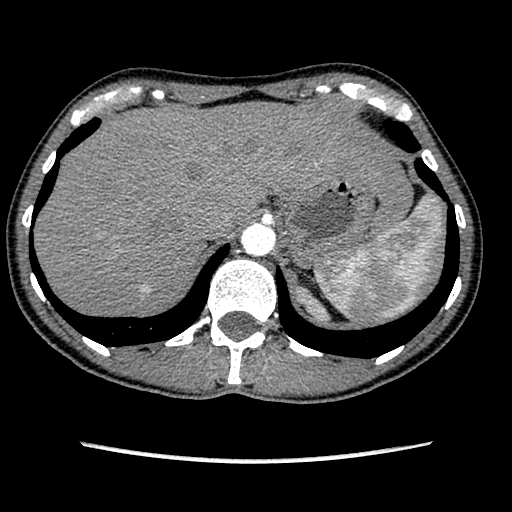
Picture 1: Contrast-enhanced CT (arterial phase), axial slice, soft-tissue window (W 350, L 50).
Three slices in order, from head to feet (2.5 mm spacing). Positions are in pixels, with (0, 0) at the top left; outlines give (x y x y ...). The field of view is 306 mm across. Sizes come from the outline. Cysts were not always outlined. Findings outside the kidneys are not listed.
[{"finding": "left kidney", "outline": "(295 287 305 287 324 306 329 316 329 325 322 325 316 323 311 319 303 306 296 303 292 295 292 290)"}]
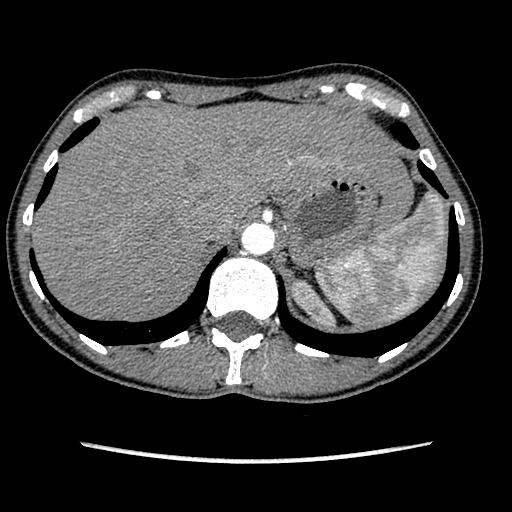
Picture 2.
[{"finding": "left kidney", "outline": "(299 280 308 283 333 316 334 329 329 330 320 328 314 324 300 306 296 305 290 292 292 283)"}]
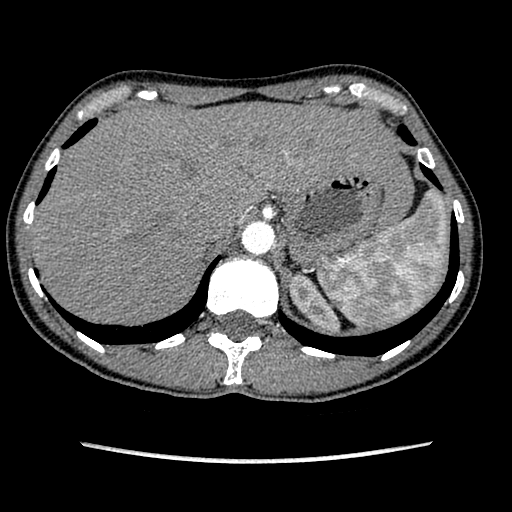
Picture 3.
[{"finding": "left kidney", "outline": "(296 273 309 277 339 321 338 333 330 334 321 331 297 309 289 289 291 278)"}]